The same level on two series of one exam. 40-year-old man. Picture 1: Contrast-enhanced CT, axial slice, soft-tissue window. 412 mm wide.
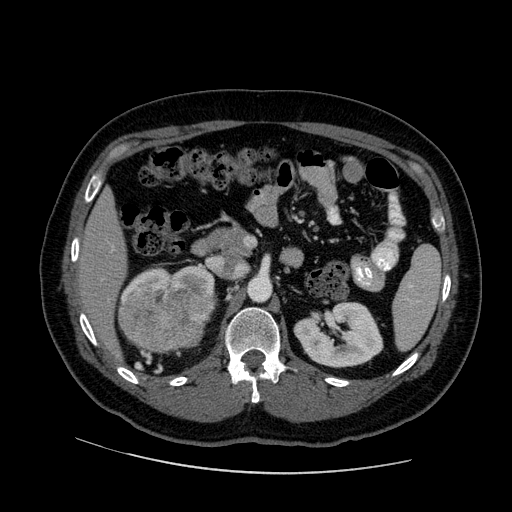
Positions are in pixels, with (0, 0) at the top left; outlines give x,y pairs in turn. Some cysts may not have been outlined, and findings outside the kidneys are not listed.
FINDINGS:
1. Region outlined for the mass in the right kidney: outline (152,284,173,284,213,295,215,299,214,308,205,324,198,345,162,353,138,348,128,341,118,324,118,308,136,289).
2. The picture shows the right kidney, outline (198,265,210,271,214,281,214,294,211,295,173,284,152,283,136,289,120,302,124,287,136,275,148,268,165,268,171,273,186,266).
3. The left kidney is seen (74 × 54 mm); outline (348,302,363,305,377,326,382,349,367,361,349,366,334,367,311,360,294,333,295,323,314,318,323,333,338,345,342,342,342,333,349,328,345,322,333,320,333,309,337,304).
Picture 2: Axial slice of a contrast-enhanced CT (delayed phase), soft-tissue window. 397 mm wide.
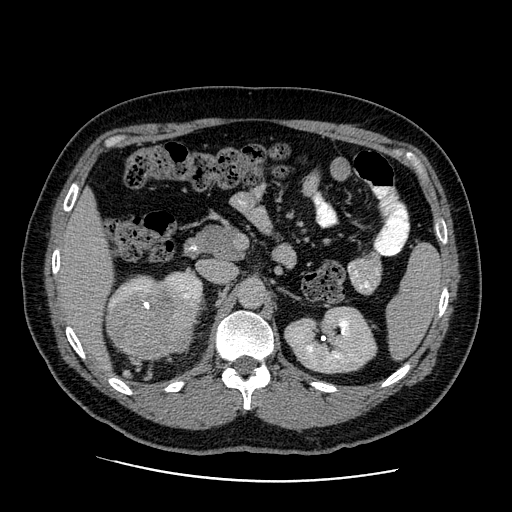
FINDINGS:
1. The picture shows the region outlined for the mass in the right kidney, outline (188,277,200,294,201,301,188,351,170,353,156,360,142,360,122,352,113,345,106,332,105,318,118,302,134,290,158,282,176,282,180,278).
2. The right kidney is seen; outline (190,270,202,283,202,298,187,276,175,281,157,281,133,290,107,312,109,298,114,290,136,275,146,275,160,281,172,272).
3. The picture shows the left kidney, 74 × 52 mm; outline (334,307,350,307,360,311,368,324,376,351,359,369,334,373,316,371,305,367,297,359,284,338,286,326,304,317,319,321,326,311).
IMPRESSION: Pathology of the mass in the right kidney: renal cell carcinoma of the clear cell type.